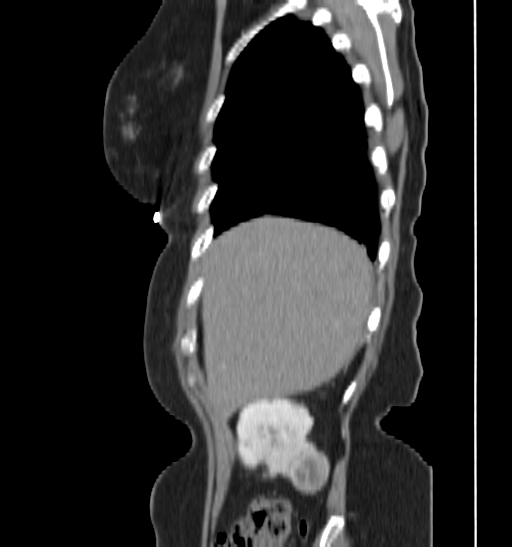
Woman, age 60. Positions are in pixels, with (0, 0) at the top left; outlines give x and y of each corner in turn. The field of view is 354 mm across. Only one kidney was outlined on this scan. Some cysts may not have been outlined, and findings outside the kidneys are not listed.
[{"finding": "right kidney", "details": "60 × 49 mm, averaging 145 HU", "outline": "<outline>284 396 305 405 314 418 307 436 316 449 312 446 299 452 286 465 282 476 279 474 267 477 262 475 265 471 263 464 248 468 242 464 235 445 236 423 245 405 257 399</outline>"}, {"finding": "mass in the right kidney", "details": "33 × 30 mm, mean 65 HU", "outline": "<outline>311 447 322 452 329 462 329 472 327 480 321 489 313 494 305 494 296 489 284 473 286 465 294 457</outline>"}]
The mass in the right kidney proved to be chromophobe renal cell carcinoma.
Sagittal reformat of a contrast-enhanced CT (arterial phase), soft-tissue window (W 400, L 40).